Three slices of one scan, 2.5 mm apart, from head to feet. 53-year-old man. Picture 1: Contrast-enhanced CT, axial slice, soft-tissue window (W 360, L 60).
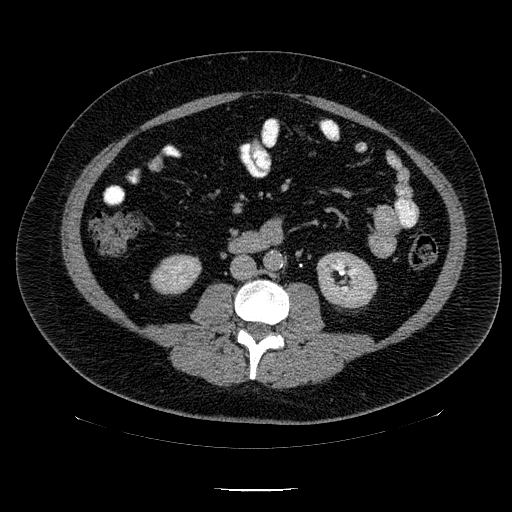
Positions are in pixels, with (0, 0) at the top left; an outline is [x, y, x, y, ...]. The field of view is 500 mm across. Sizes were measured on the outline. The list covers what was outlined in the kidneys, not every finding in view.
The right kidney is seen (5.3 cm in long axis, about 110 HU); outline [183, 254, 199, 259, 200, 273, 183, 292, 165, 294, 152, 287, 151, 274, 164, 258]. The picture shows the left kidney, 6.4 cm in long axis, averaging 110 HU; outline [345, 251, 360, 257, 370, 266, 377, 285, 368, 304, 348, 308, 328, 302, 321, 292, 317, 263, 322, 256, 331, 252].
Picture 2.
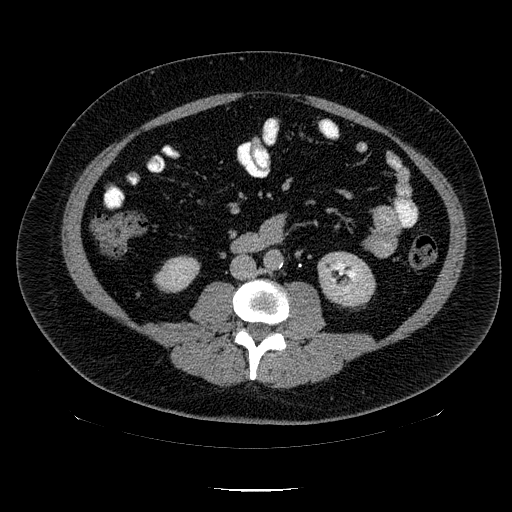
Right kidney: 4.9 × 3.4 cm, averaging 105 HU; outline [180, 256, 192, 257, 200, 264, 199, 271, 191, 283, 180, 291, 164, 292, 154, 283, 154, 274, 160, 269, 166, 260]. The picture shows the left kidney, 6.3 × 5.2 cm, about 110 HU; outline [345, 251, 365, 261, 375, 281, 374, 292, 369, 301, 362, 306, 341, 306, 330, 302, 323, 293, 319, 281, 317, 264, 322, 256, 330, 252].
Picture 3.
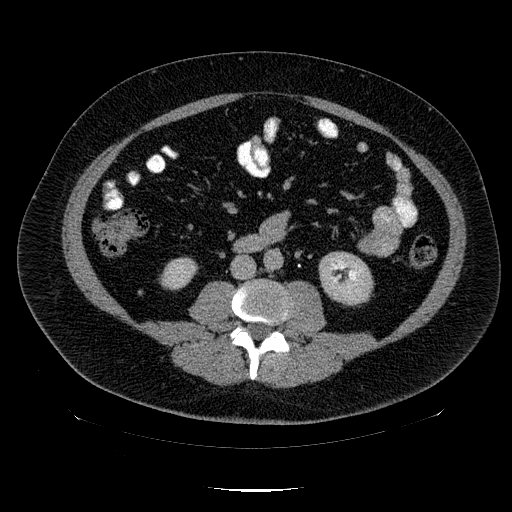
Right kidney: 4.2 cm in long axis, about 105 HU; outline [180, 257, 188, 257, 195, 261, 198, 268, 190, 282, 180, 289, 164, 289, 159, 283, 158, 277, 169, 260]. Left kidney: 6.3 × 5.0 cm, about 110 HU; outline [333, 251, 343, 251, 362, 259, 369, 268, 374, 282, 369, 300, 355, 306, 347, 306, 330, 299, 324, 292, 319, 278, 318, 266, 322, 257].